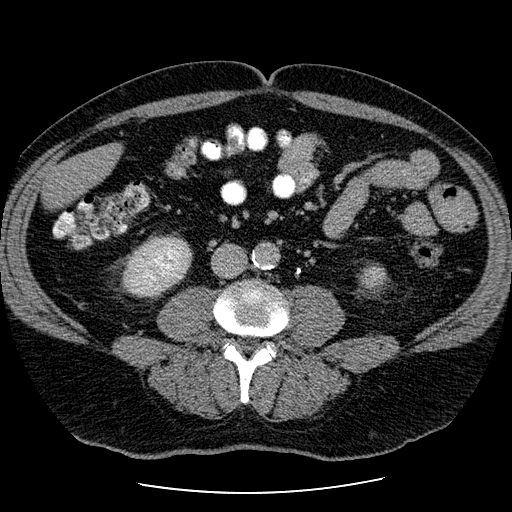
Picture 1: Delayed-phase CT, axial slice, soft-tissue window.
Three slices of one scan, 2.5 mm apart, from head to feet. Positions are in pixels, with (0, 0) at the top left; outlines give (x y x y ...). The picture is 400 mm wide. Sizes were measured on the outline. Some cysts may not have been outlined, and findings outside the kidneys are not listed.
Right kidney: 6.2 × 4.2 cm; outline (171 235 187 242 192 253 191 260 179 283 153 298 137 297 124 291 121 286 122 273 128 256 137 247 154 236). Left kidney: 2.4 × 2.2 cm; outline (370 264 377 264 383 267 385 270 388 277 388 280 386 284 380 290 376 291 372 291 364 288 360 286 359 282 358 276 365 266).
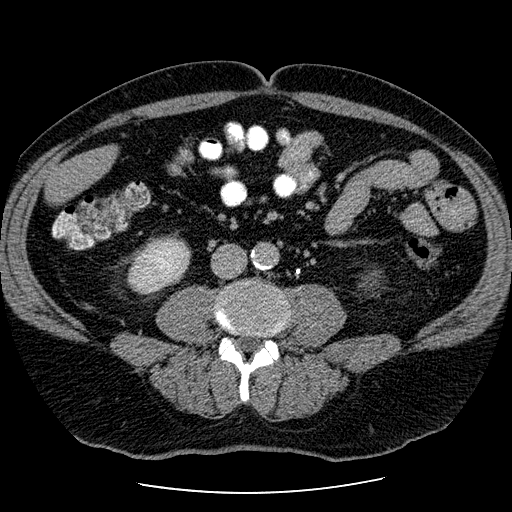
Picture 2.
The right kidney is seen (5.6 × 3.9 cm); outline (173 237 182 240 190 251 190 257 179 281 147 295 133 291 126 279 133 254 154 238). Left kidney: 1.6 × 1.0 cm; outline (373 270 381 271 377 284 372 285 364 282 364 277).
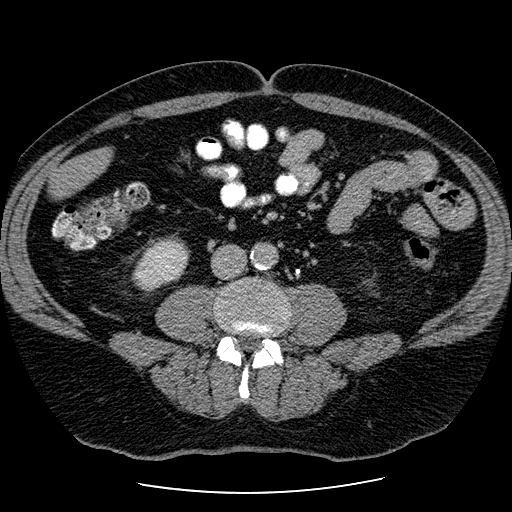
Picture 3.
The picture shows the right kidney, 5.1 × 3.5 cm; outline (164 238 180 240 189 253 187 264 178 280 149 292 134 286 131 278 133 269 147 246).